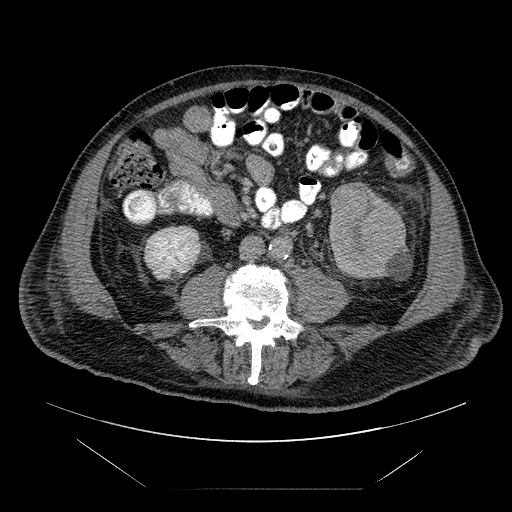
Axial slice of a contrast-enhanced CT, soft-tissue window.
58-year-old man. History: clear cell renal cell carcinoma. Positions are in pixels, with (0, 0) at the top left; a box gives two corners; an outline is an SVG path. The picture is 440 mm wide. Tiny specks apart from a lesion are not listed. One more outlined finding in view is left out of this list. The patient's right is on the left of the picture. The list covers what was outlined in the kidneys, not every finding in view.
- Right kidney: 55 mm in long axis; outline M171 225L192 226L197 231L201 244L193 268L182 275L172 268L168 275L170 279H156L143 259L148 237L155 231Z
- Cyst in the lower pole of the right kidney: 11 × 10 mm; box x1=169 y1=269 x2=181 y2=280
- Cyst in the left kidney: 100 × 70 mm; outline M349 182L366 183L401 214L406 230L405 243L412 255L413 264L407 279L397 281L388 276L358 278L349 276L338 268L333 255L329 227L332 214L331 196L340 185Z